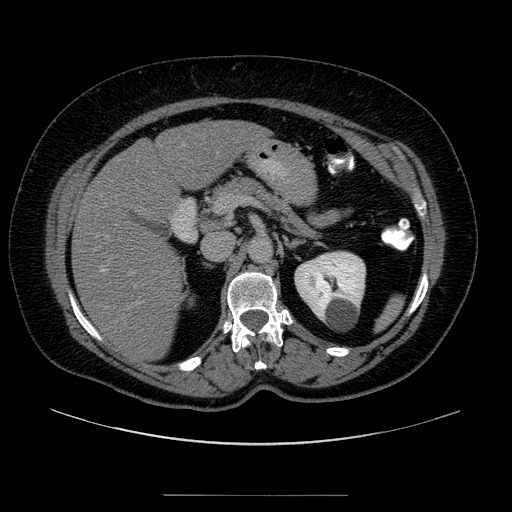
Picture 1: Axial slice of a delayed-phase CT, soft-tissue window (W 400, L 90).
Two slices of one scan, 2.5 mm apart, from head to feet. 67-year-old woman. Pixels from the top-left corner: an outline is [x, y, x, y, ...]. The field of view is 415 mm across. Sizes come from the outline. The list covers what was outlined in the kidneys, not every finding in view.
- Right kidney: 14 × 10 mm, about 15 HU; outline [187, 291, 194, 294, 195, 296, 194, 304, 189, 308, 187, 307, 184, 299, 184, 292]
- Left kidney: 63 × 60 mm, averaging 175 HU; outline [341, 250, 356, 254, 365, 264, 365, 291, 359, 313, 350, 300, 333, 296, 325, 306, 324, 323, 296, 291, 294, 271, 298, 265, 319, 254]
- Left renal cyst: 30 × 29 mm, averaging 20 HU; outline [333, 297, 340, 297, 353, 302, 358, 309, 358, 316, 353, 327, 345, 331, 329, 328, 325, 321, 326, 306]
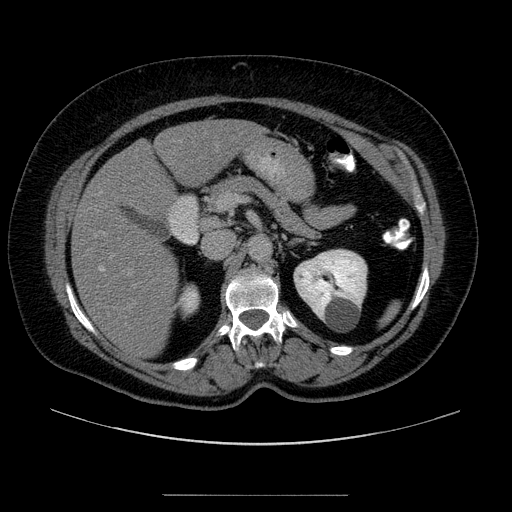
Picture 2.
- Right kidney: 31 × 18 mm; outline [187, 282, 191, 282, 194, 283, 198, 289, 200, 295, 200, 302, 196, 312, 192, 315, 182, 318, 180, 315, 180, 309, 177, 302, 180, 292, 183, 285]
- Left kidney: 64 mm in long axis; outline [331, 249, 353, 251, 365, 259, 367, 267, 366, 291, 361, 309, 347, 298, 332, 297, 324, 307, 325, 323, 296, 291, 293, 281, 294, 269, 305, 260]
- Left renal cyst: 31 × 30 mm, about 20 HU; outline [339, 296, 347, 298, 359, 307, 360, 314, 353, 328, 341, 332, 329, 328, 326, 324, 324, 314, 325, 308, 332, 297]